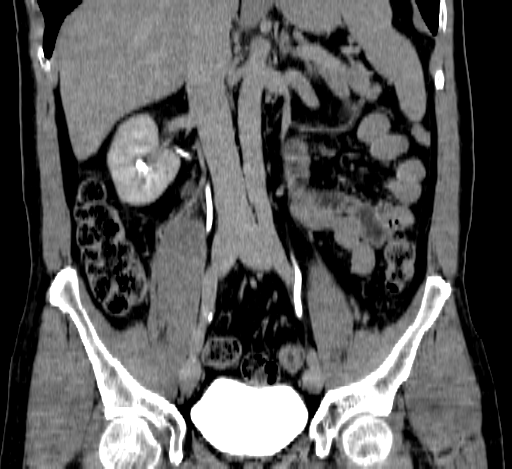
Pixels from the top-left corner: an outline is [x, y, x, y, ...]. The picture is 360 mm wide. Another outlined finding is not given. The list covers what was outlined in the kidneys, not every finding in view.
Right kidney: 67 × 51 mm; outline [134, 114, 153, 114, 162, 141, 173, 150, 179, 160, 177, 173, 171, 183, 148, 205, 128, 205, 120, 201, 107, 162, 114, 132, 118, 125].
Coronal reformat of a delayed-phase CT, soft-tissue window (W 300, L 70).